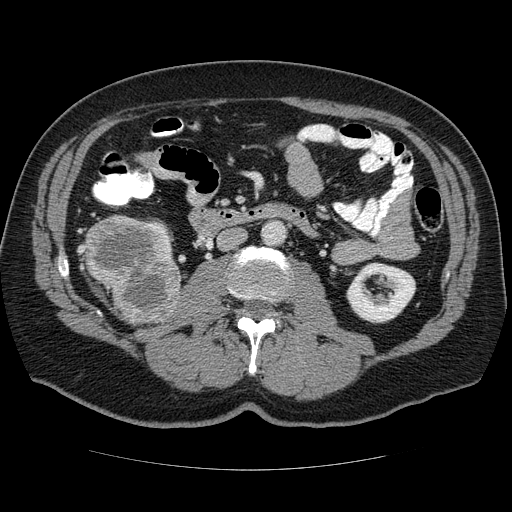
Picture 1: Contrast-enhanced CT (venous phase), axial slice, soft-tissue window (W 400, L 50).
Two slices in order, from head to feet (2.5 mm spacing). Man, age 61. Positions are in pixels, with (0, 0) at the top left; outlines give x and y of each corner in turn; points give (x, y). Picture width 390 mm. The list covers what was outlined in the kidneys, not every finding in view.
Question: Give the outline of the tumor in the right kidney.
Answer: <outline>112 215 122 215 153 222 170 244 172 259 180 276 179 297 170 318 163 322 133 325 121 319 113 307 109 289 97 283 86 267 84 242 87 231 93 224</outline>, 9.2 × 6.3 cm.
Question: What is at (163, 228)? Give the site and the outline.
Answer: Right kidney; <outline>158 220 165 224 170 238 170 243 153 221</outline>.
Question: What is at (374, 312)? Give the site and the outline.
Answer: Left kidney, 5.4 × 4.6 cm; <outline>372 263 399 268 408 272 415 282 415 291 401 312 394 318 380 323 360 318 352 310 347 298 348 288 361 268</outline>.
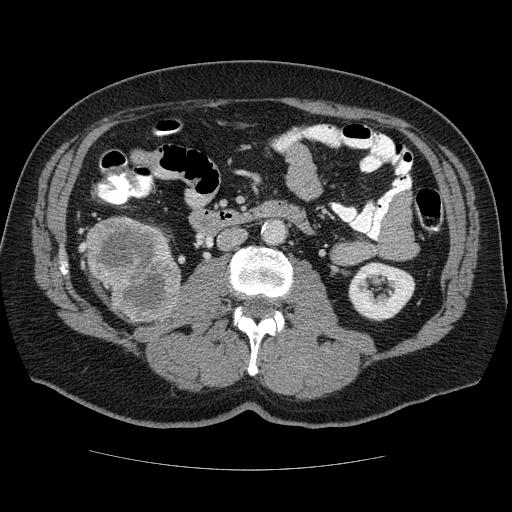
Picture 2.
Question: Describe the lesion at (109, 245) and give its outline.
Answer: Tumor in the right kidney, 9.1 × 6.2 cm; <outline>123 216 159 227 167 240 171 254 180 273 177 301 169 317 162 320 134 323 111 308 110 290 90 275 88 268 86 238 89 228 95 224 111 217</outline>.
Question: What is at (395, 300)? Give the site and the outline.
Answer: Left kidney, 5.1 × 4.4 cm; <outline>380 263 408 273 414 281 410 299 389 318 367 318 352 304 349 295 352 278 366 264</outline>.
Pathology of the tumor in the right kidney: clear cell RCC.